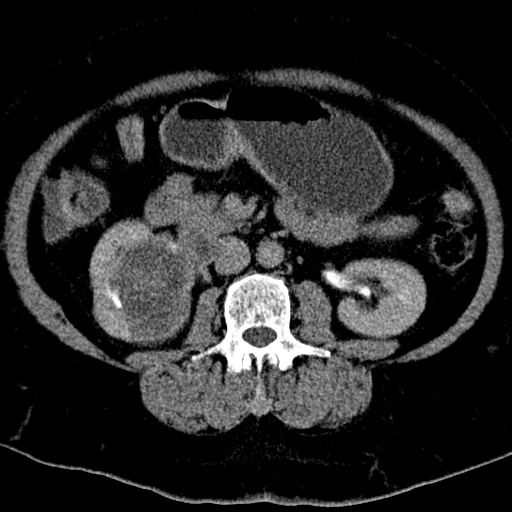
Contrast-enhanced CT (delayed phase), axial slice, soft-tissue window.
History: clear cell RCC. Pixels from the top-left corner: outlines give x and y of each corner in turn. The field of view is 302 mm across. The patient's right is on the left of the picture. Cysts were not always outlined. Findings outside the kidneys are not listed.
| Finding | Details | Position |
|---|---|---|
| Right kidney | – | <outline>138 219 149 224 154 233 163 233 168 237 137 244 119 259 109 272 109 296 115 302 107 315 106 326 110 331 126 341 109 335 95 319 89 268 96 243 109 226 118 221</outline> |
| Right renal mass | 6.6 cm in long axis | <outline>171 238 193 263 195 269 187 321 176 335 154 345 140 345 128 341 124 331 125 323 114 310 116 301 110 296 108 284 110 272 119 259 138 244 152 239</outline> |
| Left kidney | 5.6 × 5.0 cm | <outline>367 258 384 258 416 268 424 280 426 291 425 307 416 322 397 335 387 337 367 336 347 328 338 318 337 307 345 294 341 288 343 269 348 263</outline> |